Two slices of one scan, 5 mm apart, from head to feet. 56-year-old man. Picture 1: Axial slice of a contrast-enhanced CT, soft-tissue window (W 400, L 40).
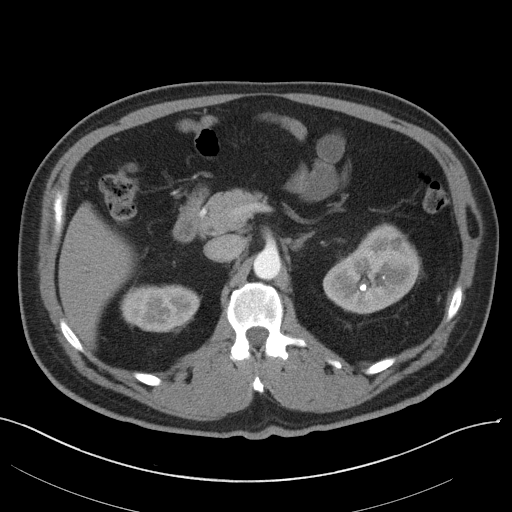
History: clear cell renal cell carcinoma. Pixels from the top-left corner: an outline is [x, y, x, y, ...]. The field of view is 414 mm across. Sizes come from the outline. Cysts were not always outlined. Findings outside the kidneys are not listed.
The picture shows the right kidney, 65 × 38 mm; outline [147, 285, 180, 285, 194, 290, 199, 298, 198, 309, 189, 322, 163, 332, 144, 330, 127, 323, 120, 307, 122, 298, 130, 288]. The picture shows the left kidney, 82 × 60 mm; outline [380, 224, 393, 225, 413, 246, 419, 259, 419, 271, 413, 287, 399, 300, 371, 313, 348, 311, 329, 300, 323, 286, 323, 279, 327, 271, 340, 259, 356, 249, 367, 232].
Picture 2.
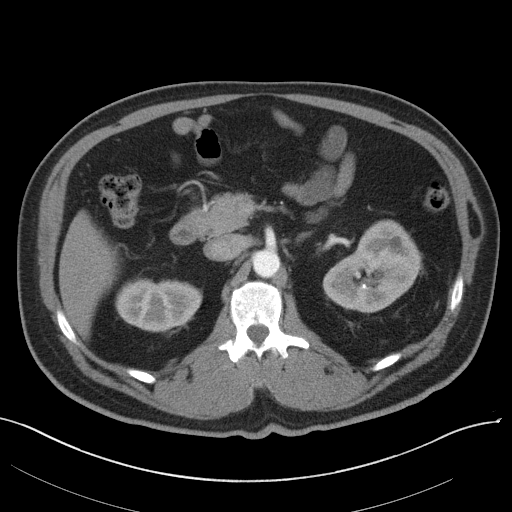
Right kidney: 71 mm in long axis; outline [136, 278, 151, 279, 156, 283, 168, 279, 186, 282, 199, 288, 202, 297, 198, 310, 184, 326, 164, 331, 150, 331, 127, 323, 118, 313, 115, 301, 122, 285]. The picture shows the left kidney, 84 mm in long axis; outline [387, 219, 400, 224, 421, 255, 420, 269, 412, 286, 389, 305, 369, 313, 347, 309, 327, 298, 323, 287, 324, 277, 330, 267, 355, 249, 365, 229].